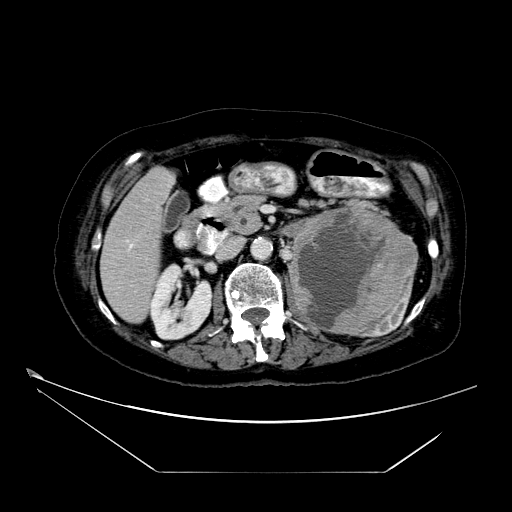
TECHNIQUE: Contrast-enhanced CT, axial slice, soft-tissue window.
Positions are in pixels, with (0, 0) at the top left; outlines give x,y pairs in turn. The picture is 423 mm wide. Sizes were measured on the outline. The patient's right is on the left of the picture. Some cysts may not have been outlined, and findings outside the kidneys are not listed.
FINDINGS:
1. The picture shows the right kidney, 6.3 × 4.9 cm; outline (176,264,183,272,179,298,184,304,189,298,186,284,191,291,196,280,208,281,211,288,211,306,198,329,179,339,163,339,154,328,151,302,161,273,168,266).
2. The picture shows the region outlined for the mass in the left kidney, outline (357,201,368,203,395,222,399,231,411,238,418,256,408,298,384,317,371,336,333,333,298,319,288,266,293,258,294,238,306,218).
3. The picture shows the left kidney, outline (408,299,406,310,398,327,386,334,373,336,384,317,397,310,403,301).
IMPRESSION: Tissue diagnosis of the mass in the left kidney: clear cell renal cell carcinoma.